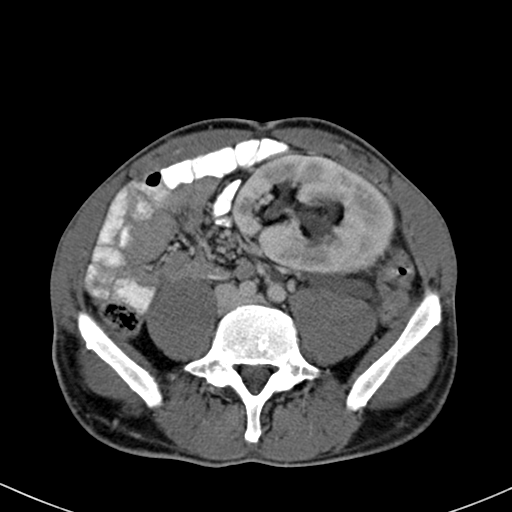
Picture 1: Axial slice of a contrast-enhanced CT, soft-tissue window (W 450, L 110).
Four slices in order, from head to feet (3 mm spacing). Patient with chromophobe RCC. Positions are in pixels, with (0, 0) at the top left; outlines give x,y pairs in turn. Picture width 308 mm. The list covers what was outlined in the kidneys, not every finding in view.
- Left kidney: 99 × 71 mm; outline (293,153,326,157,367,179,387,198,395,218,394,235,382,256,364,271,341,274,298,271,272,262,265,256,256,238,244,236,239,231,232,214,238,192,255,169,275,158)
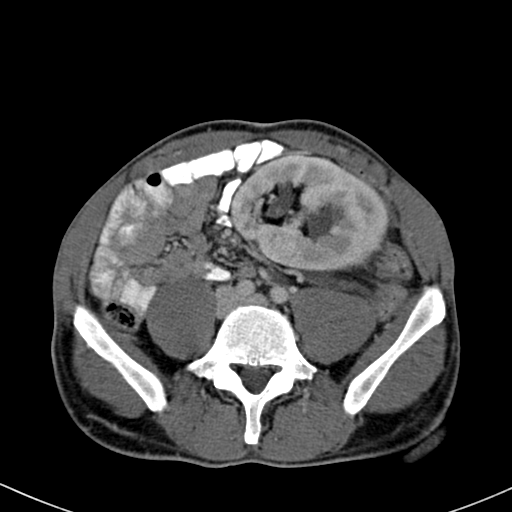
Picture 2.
- Left kidney: 96 mm in long axis; outline (292,153,323,158,362,179,382,197,388,212,387,234,379,249,358,266,330,271,284,266,265,256,257,243,245,239,237,232,231,214,234,197,250,174,274,159)
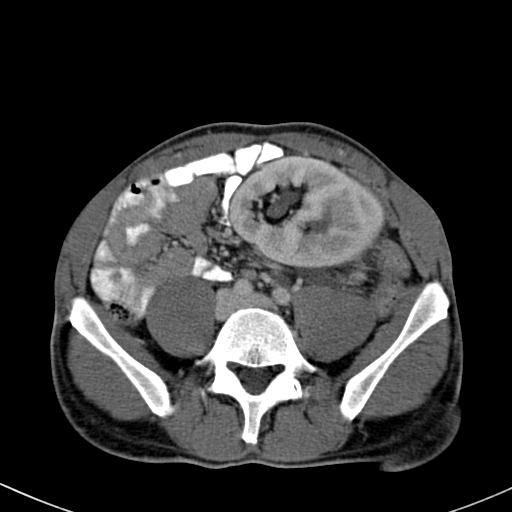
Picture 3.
- Left kidney: 94 mm in long axis; outline (288,156,315,158,331,163,369,188,382,204,384,224,372,247,352,261,330,267,290,266,264,256,234,230,229,215,234,194,250,174,265,164)
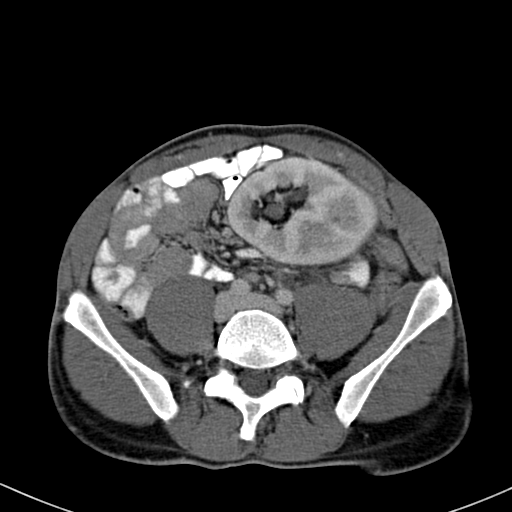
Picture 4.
- Left kidney: 91 × 64 mm; outline (300,157,316,159,337,169,363,188,377,207,378,222,367,242,348,257,322,264,290,264,275,261,238,236,229,223,228,204,250,174,280,159)